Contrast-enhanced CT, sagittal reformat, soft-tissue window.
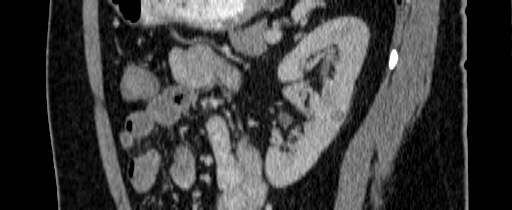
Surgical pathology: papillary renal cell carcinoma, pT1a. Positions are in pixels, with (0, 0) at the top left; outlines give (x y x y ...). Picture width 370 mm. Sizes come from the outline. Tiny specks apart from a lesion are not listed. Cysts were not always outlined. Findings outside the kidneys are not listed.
The picture shows the left kidney, outline (335 17 358 17 368 28 369 34 359 73 354 81 349 110 346 112 338 107 333 108 329 117 340 126 333 139 303 176 290 184 276 187 269 181 265 169 268 149 276 141 286 144 293 140 297 133 301 131 308 117 306 109 308 92 320 92 324 75 330 76 333 69 331 64 324 65 323 55 308 61 300 83 305 89 301 93 303 106 298 107 285 92 294 87 296 83 282 82 279 79 278 67 280 61 294 49 303 36 323 22). The picture shows a mass in the middle part of the left kidney, 13 × 12 mm; outline (333 108 338 108 344 111 346 114 344 120 341 123 336 123 329 117).